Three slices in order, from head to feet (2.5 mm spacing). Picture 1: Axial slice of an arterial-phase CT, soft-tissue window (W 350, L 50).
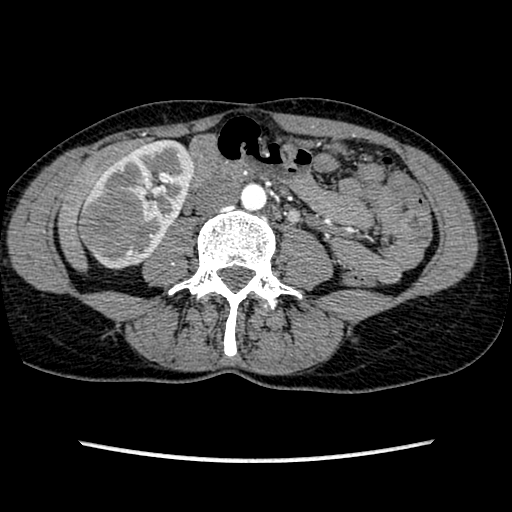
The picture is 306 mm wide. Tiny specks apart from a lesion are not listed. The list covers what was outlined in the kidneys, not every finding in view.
| Finding | Details |
|---|---|
| Tumor in the lower pole of the right kidney | 44 × 38 mm, about 60 HU |
| Right kidney | – |
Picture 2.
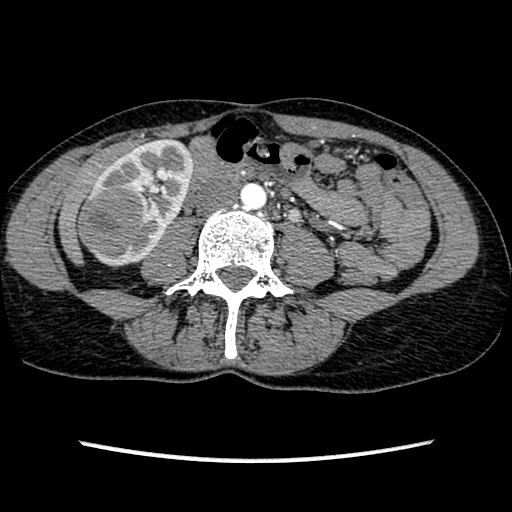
| Finding | Details |
|---|---|
| Tumor in the lower pole of the right kidney | 45 × 40 mm, about 55 HU |
| Right kidney | – |
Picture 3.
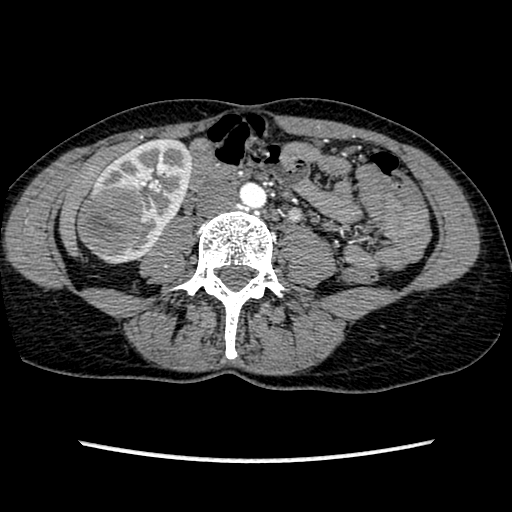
| Finding | Details |
|---|---|
| Tumor in the lower pole of the right kidney | 45 × 42 mm, averaging 55 HU |
| Right kidney | – |
Pathology of the tumor in the lower pole of the right kidney: papillary renal cell carcinoma.